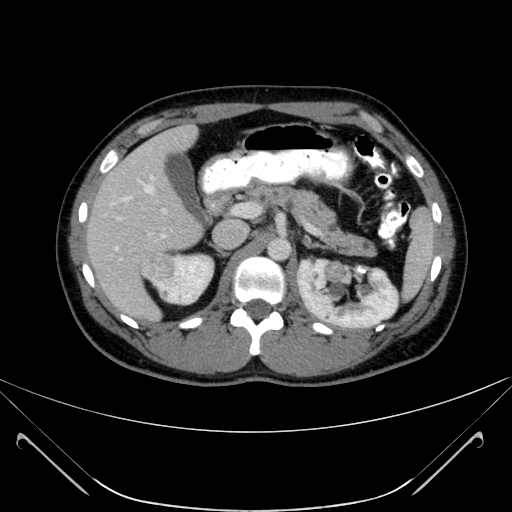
TECHNIQUE: Venous-phase CT, axial slice, soft-tissue window.
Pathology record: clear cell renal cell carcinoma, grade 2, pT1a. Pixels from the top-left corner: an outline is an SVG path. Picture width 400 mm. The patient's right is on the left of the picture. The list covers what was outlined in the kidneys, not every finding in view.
FINDINGS:
1. The picture shows a tumor in the upper pole of the right kidney, 33 mm in long axis; outline M173 250L177 251V254L173 258L174 272L171 278L164 281L153 282L141 274V263L148 254Z.
2. Right kidney: 53 × 36 mm; outline M201 252L212 256L213 275L198 299L186 305L168 303L160 299L151 282H164L173 276L174 258L178 253Z.
3. Left kidney: 85 × 53 mm; outline M317 258L330 261L324 269L328 280L325 285L330 296L340 297L335 302L336 305L358 300L356 288L359 284L362 285L359 290L362 297L373 291L365 275L341 282L346 274L344 266L350 269L366 266L383 270L397 291L398 304L395 313L371 327H344L318 319L307 311L301 299L297 275L301 260L306 259L313 265Z.